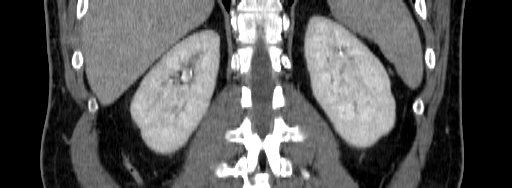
Contrast-enhanced CT, coronal reformat, soft-tissue window (W 400, L 90).
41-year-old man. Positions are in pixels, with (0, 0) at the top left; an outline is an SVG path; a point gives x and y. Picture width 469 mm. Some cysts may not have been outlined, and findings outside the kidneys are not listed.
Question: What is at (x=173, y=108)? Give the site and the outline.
Answer: Right kidney, 12.6 cm in long axis, about 165 HU; outline M199 30H214L219 35V69L208 108L181 149L172 154H157L147 147L132 119L129 107L143 77L174 44Z.
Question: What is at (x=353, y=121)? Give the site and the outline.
Answer: Left kidney, 13.2 cm in long axis, mean 175 HU; outline M312 16H325L342 25L375 54L386 71L395 101V123L390 132L367 149H356L340 138L312 94L303 45L305 27Z.